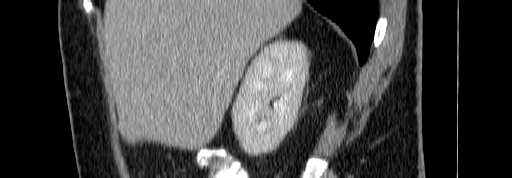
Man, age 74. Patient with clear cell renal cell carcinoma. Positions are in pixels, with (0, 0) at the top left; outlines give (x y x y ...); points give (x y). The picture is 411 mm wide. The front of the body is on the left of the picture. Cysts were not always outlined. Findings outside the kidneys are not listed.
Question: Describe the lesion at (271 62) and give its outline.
Answer: Edge of the right renal mass, 1.3 × 0.7 cm; outline (263 53 268 53 274 57 276 60 275 64 269 64 263 58).
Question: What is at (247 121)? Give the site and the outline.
Answer: Right kidney, 10.1 × 5.3 cm; outline (283 38 287 41 302 41 309 51 309 67 297 120 273 152 249 155 243 152 236 139 231 110 250 62 271 41).
Sagittal reformat of a delayed-phase CT, soft-tissue window (W 350, L 50).